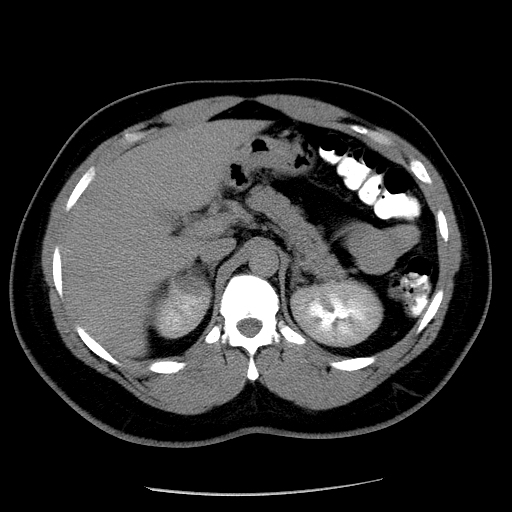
Picture 1: Contrast-enhanced CT (delayed phase), axial slice, soft-tissue window.
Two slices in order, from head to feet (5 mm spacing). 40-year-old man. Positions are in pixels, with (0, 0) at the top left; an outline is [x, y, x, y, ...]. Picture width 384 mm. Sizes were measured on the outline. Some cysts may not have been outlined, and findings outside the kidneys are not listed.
[{"finding": "right kidney", "details": "52 × 38 mm", "outline": "[171, 279, 173, 279, 181, 292, 198, 297, 210, 287, 211, 297, 209, 306, 195, 329, 176, 338, 165, 338, 158, 335, 152, 326, 152, 306, 154, 300, 165, 292]"}, {"finding": "tumor in the upper pole of the right kidney", "details": "27 × 21 mm", "outline": "[197, 267, 204, 276, 208, 284, 208, 287, 201, 295, 198, 296, 186, 294, 181, 292, 177, 288, 174, 281, 174, 277, 180, 273, 186, 272]"}, {"finding": "left kidney", "details": "71 × 52 mm", "outline": "[348, 279, 368, 285, 382, 306, 382, 318, 374, 332, 354, 345, 336, 347, 317, 342, 299, 328, 292, 315, 290, 297, 301, 286]"}]
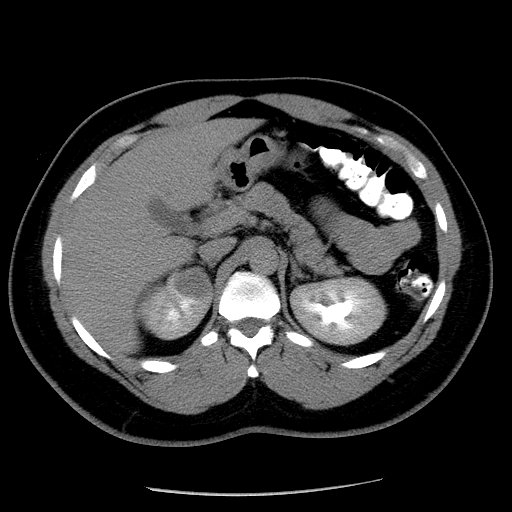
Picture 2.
[{"finding": "right kidney", "outline": "[176, 272, 173, 286, 181, 296, 197, 301, 207, 296, 212, 289, 212, 298, 208, 310, 196, 328, 183, 336, 166, 340, 144, 328, 140, 318, 139, 306, 154, 285, 162, 283, 168, 275]"}, {"finding": "tumor in the upper pole of the right kidney", "details": "30 × 25 mm", "outline": "[198, 266, 204, 268, 212, 288, 206, 296, 196, 300, 184, 297, 176, 291, 174, 286, 174, 278, 178, 271, 183, 269]"}, {"finding": "left kidney", "details": "75 × 53 mm", "outline": "[360, 277, 378, 290, 386, 304, 387, 313, 376, 332, 360, 342, 346, 346, 323, 342, 306, 332, 294, 316, 289, 297, 295, 286, 332, 278]"}]
Tissue diagnosis of the tumor in the upper pole of the right kidney: papillary RCC.